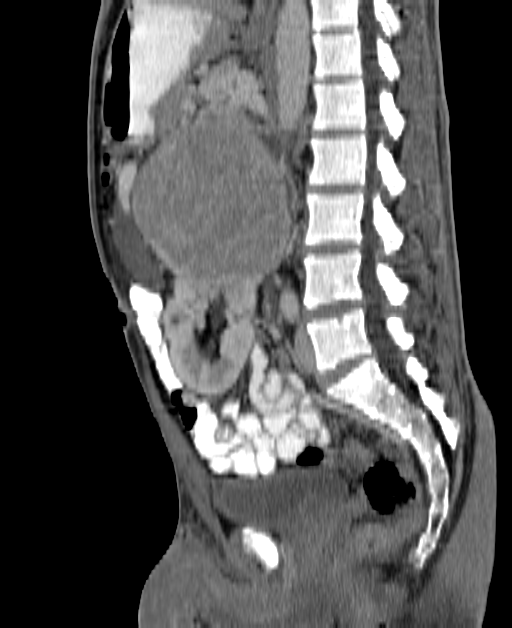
Sagittal reformat of a contrast-enhanced CT, soft-tissue window (W 450, L 110).
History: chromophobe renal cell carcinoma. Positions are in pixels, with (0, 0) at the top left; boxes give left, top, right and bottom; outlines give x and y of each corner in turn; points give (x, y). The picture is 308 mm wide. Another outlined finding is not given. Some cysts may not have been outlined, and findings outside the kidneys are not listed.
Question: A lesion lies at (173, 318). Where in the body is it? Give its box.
Answer: Left renal cyst, 5 × 5 mm; <box>171 315 178 323</box>.
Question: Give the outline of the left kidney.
Answer: <outline>257 285 256 307 248 317 254 325 256 337 236 382 223 393 193 392 178 376 169 352 162 322 167 301 177 294 216 295 205 315 205 326 200 332 196 330 195 337 202 349 212 341 215 346 212 356 216 358 219 335 227 322 222 313 223 296 240 294</outline>, 75 mm in long axis, mean 145 HU.